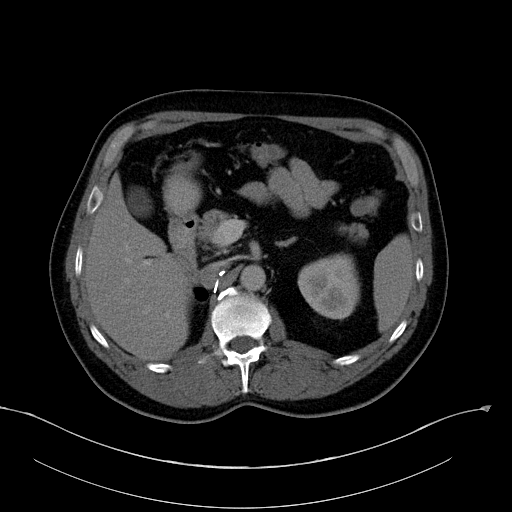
Picture 1: Axial slice of a venous-phase CT, soft-tissue window (W 450, L 110).
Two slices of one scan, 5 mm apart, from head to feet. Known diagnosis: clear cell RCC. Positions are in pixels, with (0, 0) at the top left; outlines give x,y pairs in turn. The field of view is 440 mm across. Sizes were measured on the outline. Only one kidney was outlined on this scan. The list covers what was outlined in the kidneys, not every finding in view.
The picture shows the left kidney, 5.9 × 5.7 cm, mean 100 HU; outline (341,252,351,255,359,278,359,301,345,318,329,318,315,311,308,304,299,290,298,277,299,270,306,264).
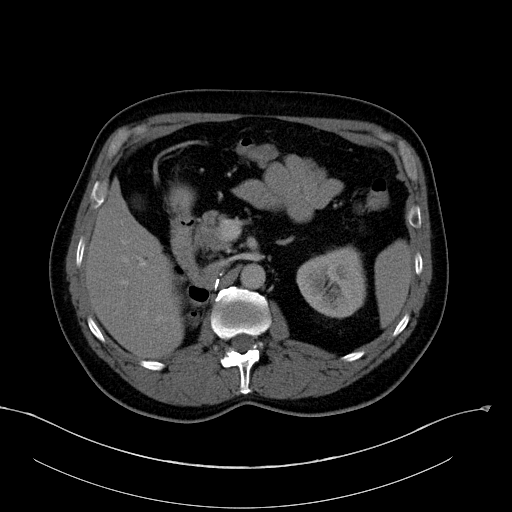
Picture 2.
The left kidney is seen (6.4 × 6.2 cm, about 100 HU); outline (351,246,360,255,365,277,365,298,362,305,352,314,342,318,330,317,316,311,306,301,296,281,297,271,301,264,328,251).